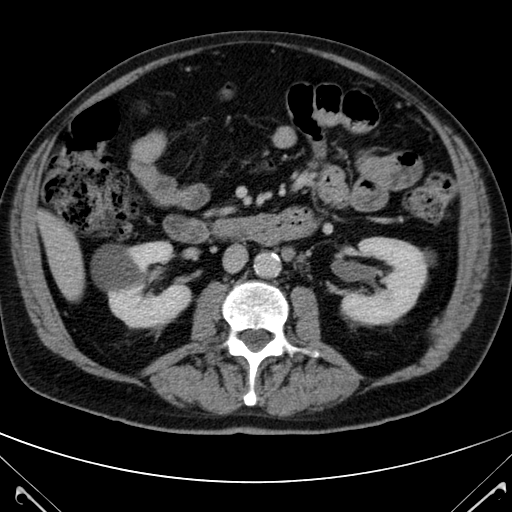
Picture 1: Venous-phase CT, axial slice, soft-tissue window (W 350, L 50).
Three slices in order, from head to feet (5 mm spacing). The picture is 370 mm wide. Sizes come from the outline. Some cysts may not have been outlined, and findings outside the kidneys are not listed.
FINDINGS:
1. The picture shows a cyst in the middle part of the right kidney, 41 mm in long axis.
2. The right kidney is seen.
3. The left kidney is seen (74 mm in long axis).
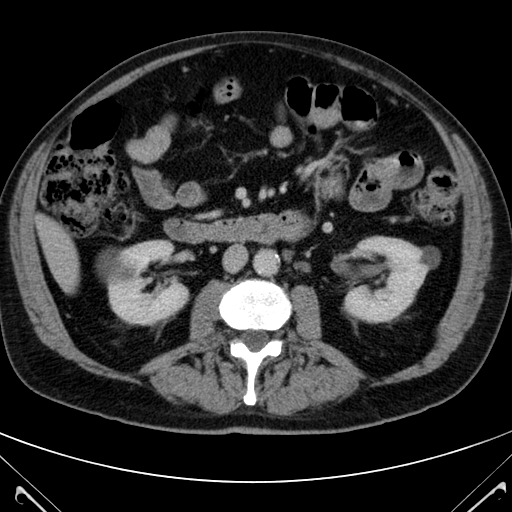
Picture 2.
FINDINGS:
1. Cyst in the middle part of the right kidney: 31 mm in long axis.
2. Right kidney: 68 mm in long axis.
3. Left kidney: 72 × 59 mm.
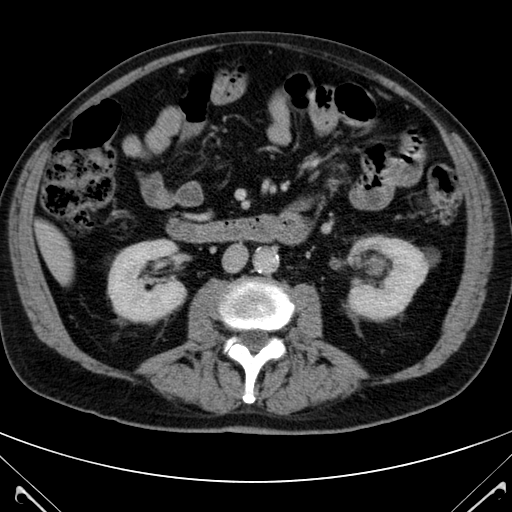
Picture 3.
FINDINGS:
1. The right kidney is seen (67 × 60 mm).
2. Outer part of the mass in the left kidney: 20 × 16 mm.
3. Left kidney: 68 mm in long axis.